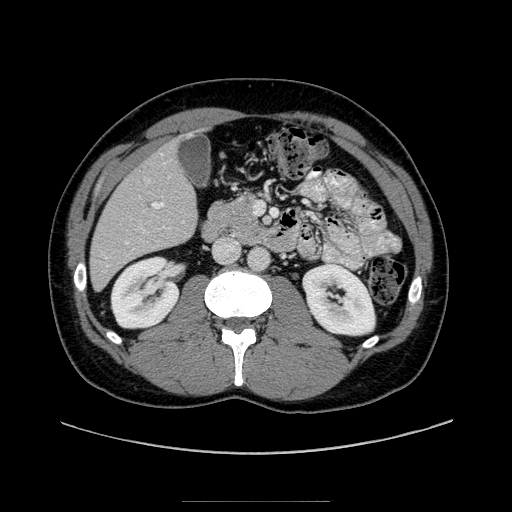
Picture 1: Axial slice of a contrast-enhanced CT, soft-tissue window (W 360, L 60).
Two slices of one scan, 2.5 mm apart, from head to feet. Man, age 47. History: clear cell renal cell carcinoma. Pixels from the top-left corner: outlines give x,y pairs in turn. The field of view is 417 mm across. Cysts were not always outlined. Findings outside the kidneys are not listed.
The picture shows the right kidney, 67 × 52 mm; outline (155,256,164,257,179,290,177,301,168,315,154,325,133,329,123,328,115,321,111,309,111,291,115,281,135,262). Left kidney: 73 × 49 mm; outline (326,264,341,266,354,274,366,287,376,319,373,331,360,335,347,335,326,330,309,309,302,285,304,275,309,270).
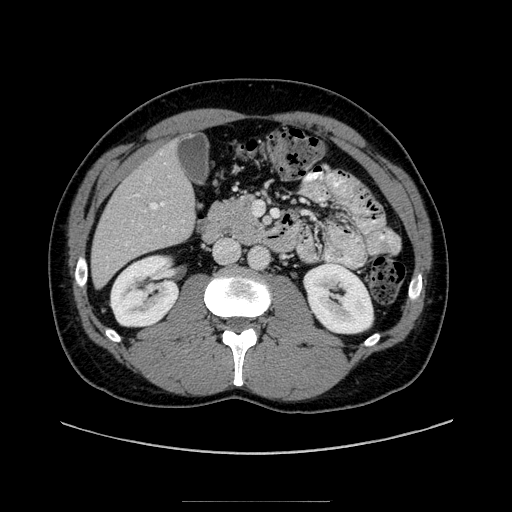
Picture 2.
The right kidney is seen (69 × 50 mm); outline (159,254,170,256,178,287,178,296,160,320,149,325,131,327,119,324,110,304,111,287,118,275,133,262,147,256). Left kidney: 69 mm in long axis; outline (330,263,340,265,355,274,365,285,373,310,371,327,365,331,342,333,331,331,324,327,310,308,303,283,304,276,309,270,321,264).